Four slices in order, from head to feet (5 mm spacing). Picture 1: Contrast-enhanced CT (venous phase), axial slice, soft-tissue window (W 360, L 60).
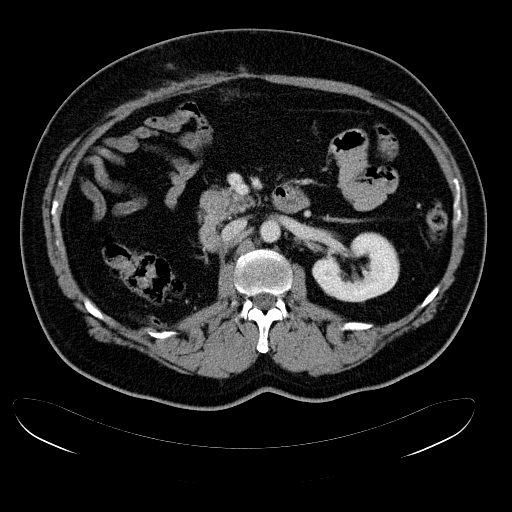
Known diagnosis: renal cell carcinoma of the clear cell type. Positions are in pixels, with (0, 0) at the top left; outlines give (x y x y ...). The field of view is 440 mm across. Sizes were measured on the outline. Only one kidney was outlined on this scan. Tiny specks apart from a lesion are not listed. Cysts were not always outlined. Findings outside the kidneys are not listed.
FINDINGS: Left kidney: 76 × 57 mm; outline (363 232 373 232 385 237 393 244 399 261 397 280 388 291 362 301 346 301 327 294 313 277 313 264 327 251 340 245 348 247 354 237).
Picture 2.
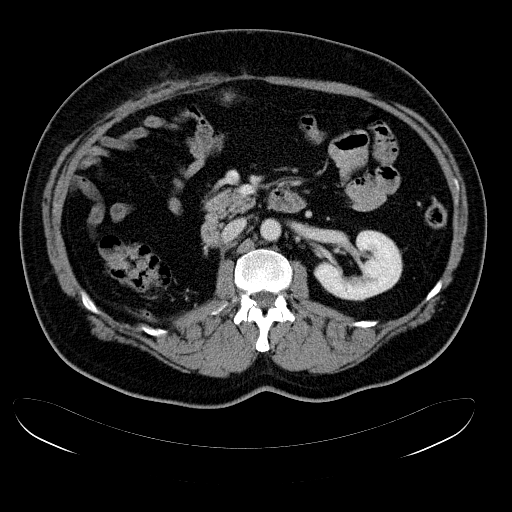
FINDINGS: The picture shows the left kidney, 78 mm in long axis; outline (362 230 375 230 391 238 401 253 402 265 400 278 386 291 361 300 340 298 326 291 313 273 315 266 330 253 344 275 359 275 359 268 349 253 333 251 348 242 354 244 357 235).
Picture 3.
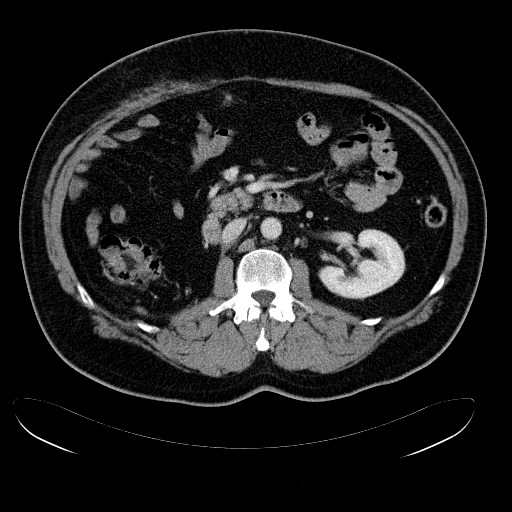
FINDINGS: Left kidney: 76 mm in long axis; outline (362 230 379 230 394 237 403 252 405 267 401 277 386 289 365 298 347 298 329 291 319 278 321 267 333 264 328 260 331 255 345 264 347 272 353 272 355 269 350 264 353 258 344 247 356 239).
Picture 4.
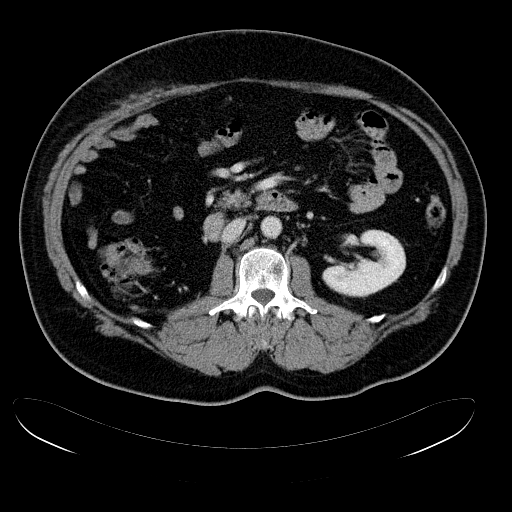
FINDINGS: The picture shows the left kidney, 74 mm in long axis; outline (383 230 399 241 405 255 404 270 394 282 361 297 350 296 333 290 324 281 323 271 332 265 330 262 332 258 352 263 356 260 355 253 375 260 372 255 373 247 350 246 364 231).